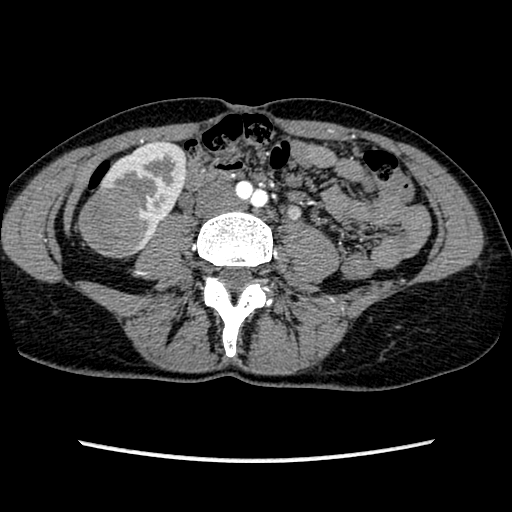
Picture 1: Axial slice of a contrast-enhanced CT (arterial phase), soft-tissue window (W 350, L 50).
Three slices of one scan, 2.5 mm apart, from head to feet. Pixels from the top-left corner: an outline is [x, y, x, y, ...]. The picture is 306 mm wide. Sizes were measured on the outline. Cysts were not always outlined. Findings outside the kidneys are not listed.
FINDINGS:
1. The picture shows a mass in the lower pole of the right kidney, 44 × 43 mm, about 60 HU; outline [100, 188, 130, 188, 141, 197, 146, 230, 131, 255, 113, 257, 100, 254, 86, 244, 76, 227, 81, 208].
2. The right kidney is seen; outline [166, 142, 176, 144, 186, 155, 186, 172, 182, 190, 171, 211, 159, 223, 151, 239, 142, 250, 133, 254, 147, 230, 142, 197, 131, 187, 99, 188, 100, 182, 114, 161, 144, 144].
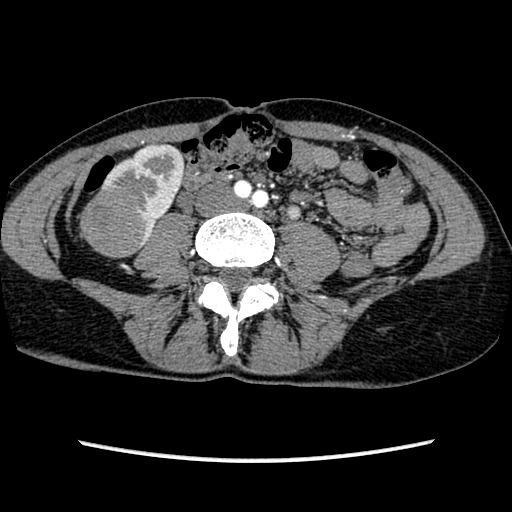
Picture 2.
FINDINGS:
1. A mass in the lower pole of the right kidney is seen (44 × 41 mm, averaging 65 HU); outline [127, 188, 138, 194, 146, 229, 138, 249, 131, 255, 111, 257, 100, 254, 80, 235, 80, 213, 100, 189].
2. The right kidney is seen; outline [150, 144, 170, 144, 180, 150, 185, 159, 181, 186, 171, 207, 155, 223, 151, 235, 139, 249, 147, 222, 138, 193, 128, 187, 100, 187, 115, 164, 131, 156, 138, 149].
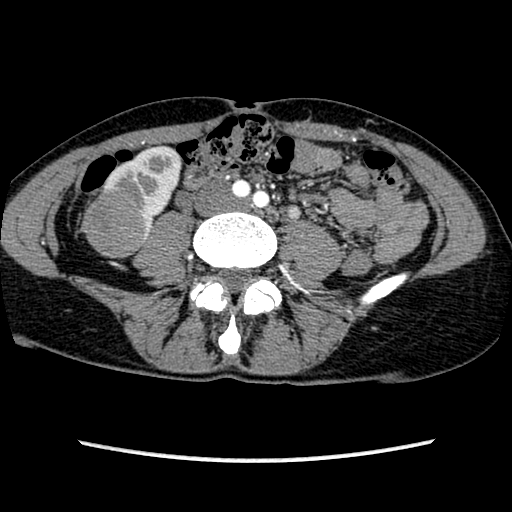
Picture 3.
FINDINGS:
1. The picture shows a mass in the lower pole of the right kidney, 42 mm in long axis, about 65 HU; outline [112, 189, 123, 189, 137, 197, 146, 222, 146, 234, 142, 244, 132, 254, 122, 257, 100, 254, 90, 245, 81, 229, 81, 219, 89, 203, 103, 191].
2. The right kidney is seen; outline [163, 145, 175, 150, 180, 157, 180, 175, 165, 207, 152, 219, 144, 240, 147, 221, 137, 197, 122, 188, 100, 193, 109, 173, 119, 164, 131, 160, 144, 149].
IMPRESSION: Pathology of the mass in the lower pole of the right kidney: papillary RCC.